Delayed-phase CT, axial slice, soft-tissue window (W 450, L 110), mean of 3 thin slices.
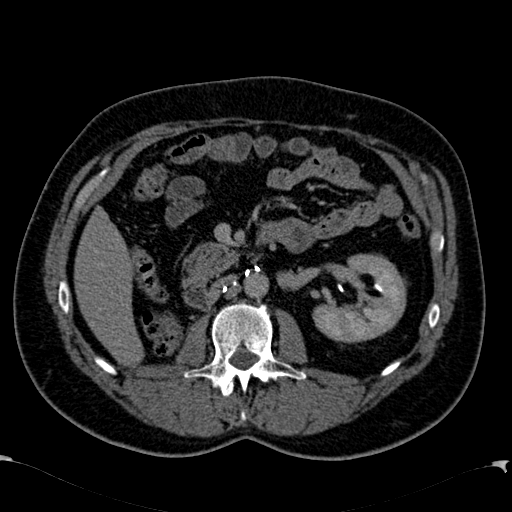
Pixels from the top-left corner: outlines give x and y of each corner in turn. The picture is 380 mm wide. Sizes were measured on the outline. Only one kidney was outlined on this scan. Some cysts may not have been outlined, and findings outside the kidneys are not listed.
FINDINGS: Left kidney: 7.5 × 6.2 cm; <outline>352 256 382 256 394 264 405 282 405 306 401 317 390 329 370 340 346 343 327 338 317 328 312 318 313 307 325 301 321 291 324 288 329 289 338 305 355 304 358 299 356 289 346 282 342 285 345 292 340 292 339 281 334 276 336 272 347 265</outline>.